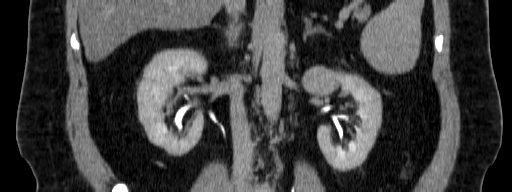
Contrast-enhanced CT, coronal reformat, soft-tissue window.
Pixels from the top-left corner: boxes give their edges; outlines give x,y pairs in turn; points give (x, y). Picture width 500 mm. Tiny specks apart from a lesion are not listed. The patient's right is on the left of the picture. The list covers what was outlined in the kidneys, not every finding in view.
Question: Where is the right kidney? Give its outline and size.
Answer: Outline (165,49,193,49,199,51,206,62,202,91,188,96,191,102,196,100,202,111,203,130,196,145,182,155,169,155,151,142,138,119,138,82,154,54), 107 × 67 mm.
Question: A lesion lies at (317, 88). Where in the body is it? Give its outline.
Answer: Mass in the upper pole of the left kidney, 36 × 30 mm; outline (321,65,332,71,336,80,336,87,331,94,325,96,315,96,306,91,302,83,302,78,304,72,310,67).
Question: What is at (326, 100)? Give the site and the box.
Answer: Left kidney (part 1 of 2), 9 × 6 mm; box (left=323, top=95, right=329, bottom=104).
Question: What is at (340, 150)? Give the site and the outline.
Answer: Left kidney (part 2 of 2); outline (334,72,349,72,362,77,377,90,382,102,381,124,372,147,360,165,348,171,338,171,327,163,317,140,317,128,329,125,332,128,333,140,339,142,337,128,330,116,338,113,355,114,354,107,340,109,341,105,353,98,348,94,338,96,341,90,337,88).
Pathology of the mass in the upper pole of the left kidney: renal cell carcinoma of the clear cell type.